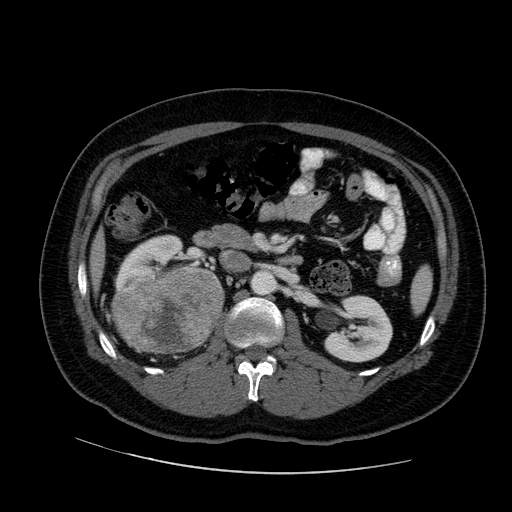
Picture 1: Contrast-enhanced CT, axial slice, soft-tissue window.
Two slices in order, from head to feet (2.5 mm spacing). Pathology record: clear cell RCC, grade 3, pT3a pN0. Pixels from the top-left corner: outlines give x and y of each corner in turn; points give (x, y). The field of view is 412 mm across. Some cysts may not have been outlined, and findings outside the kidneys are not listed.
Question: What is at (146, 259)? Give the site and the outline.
Answer: Right kidney; <outline>168 234 178 237 183 243 184 251 188 250 198 263 199 267 184 265 148 272 133 279 116 291 115 289 117 271 125 255 144 240</outline>.
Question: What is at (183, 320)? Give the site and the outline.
Answer: Region outlined for the mass in the right kidney; <outline>184 266 212 271 224 290 224 301 220 316 212 325 211 334 201 346 171 354 139 352 129 347 117 333 110 304 116 291 133 279 148 273</outline>.
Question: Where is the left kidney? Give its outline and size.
Answer: <outline>355 295 367 296 376 300 385 312 391 327 387 349 377 357 362 362 339 359 324 346 326 337 331 333 340 332 349 335 357 325 363 324 361 319 349 317 342 305 344 298</outline>, 5.7 × 5.4 cm.
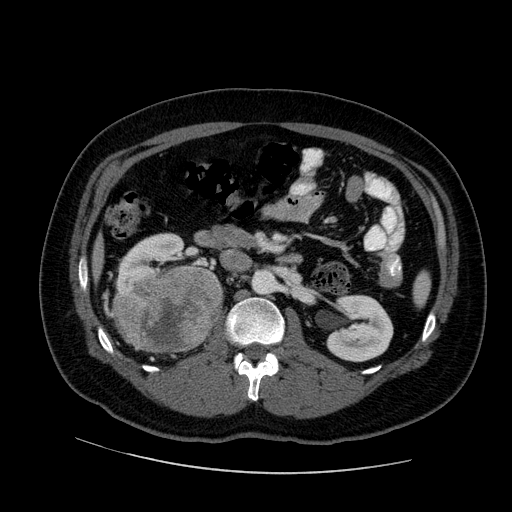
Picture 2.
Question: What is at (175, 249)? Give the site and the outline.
Answer: Right kidney; <outline>168 232 178 235 192 256 178 263 184 265 195 260 198 265 149 270 133 276 125 287 116 292 117 269 122 256 137 241 151 235</outline>.
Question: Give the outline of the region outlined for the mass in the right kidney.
Answer: <outline>188 265 212 271 223 290 222 307 210 334 195 348 170 353 146 352 134 349 117 333 111 316 112 301 116 292 125 287 133 276 150 271</outline>.
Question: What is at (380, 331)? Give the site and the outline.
Answer: Left kidney, 5.7 × 5.5 cm; <outline>348 295 365 295 376 300 386 312 392 327 392 335 387 349 373 358 359 362 342 359 327 346 327 338 333 332 364 322 363 319 351 318 338 308 337 299</outline>.